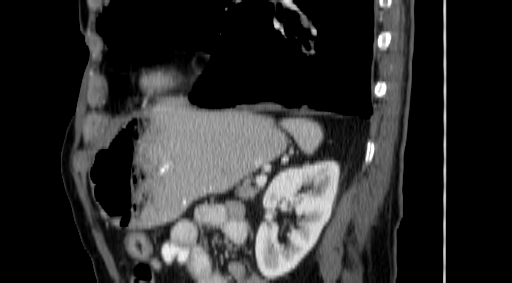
Sagittal reformat of a contrast-enhanced CT, soft-tissue window (W 450, L 110).
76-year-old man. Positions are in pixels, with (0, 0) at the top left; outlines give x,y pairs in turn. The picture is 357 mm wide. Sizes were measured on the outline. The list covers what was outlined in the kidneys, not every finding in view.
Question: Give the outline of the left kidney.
Answer: Outline (316,161,337,162,339,166,336,196,329,217,315,243,291,271,281,275,263,274,258,268,255,252,259,225,268,219,269,224,276,230,277,239,280,242,284,243,287,232,298,220,294,212,283,207,270,217,263,206,262,198,270,182,284,169,295,165,309,165), 9.4 cm in long axis.